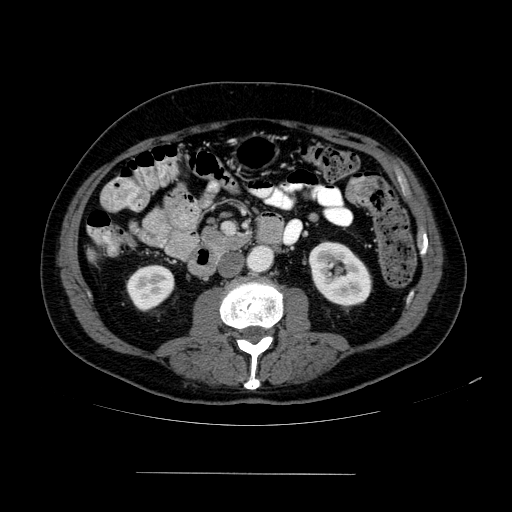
Picture 1: Axial slice of a contrast-enhanced CT, soft-tissue window (W 400, L 90).
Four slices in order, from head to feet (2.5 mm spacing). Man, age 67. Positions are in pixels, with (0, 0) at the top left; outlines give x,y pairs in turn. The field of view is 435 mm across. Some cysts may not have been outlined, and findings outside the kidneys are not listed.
The picture shows the right kidney, 42 mm in long axis, mean 195 HU; outline (156,265,169,269,173,276,173,289,169,296,159,304,149,309,141,310,132,303,127,290,127,283,130,277,138,269). The left kidney is seen (63 × 44 mm); outline (325,242,344,245,363,262,371,282,371,289,365,301,350,305,336,304,321,294,313,282,309,263,313,247).
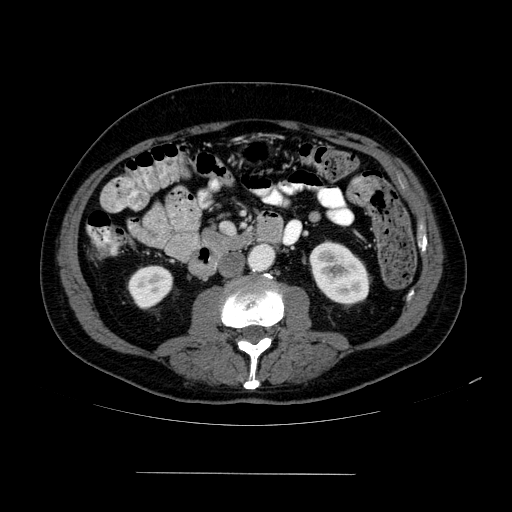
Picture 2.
The right kidney is seen (40 mm in long axis, about 200 HU); outline (157,266,168,270,172,278,169,293,160,302,147,308,141,308,136,305,128,288,128,283,132,274,140,268). Left kidney: 61 × 42 mm; outline (325,242,343,245,362,262,368,279,368,292,364,300,342,304,321,292,313,277,310,254,316,245).
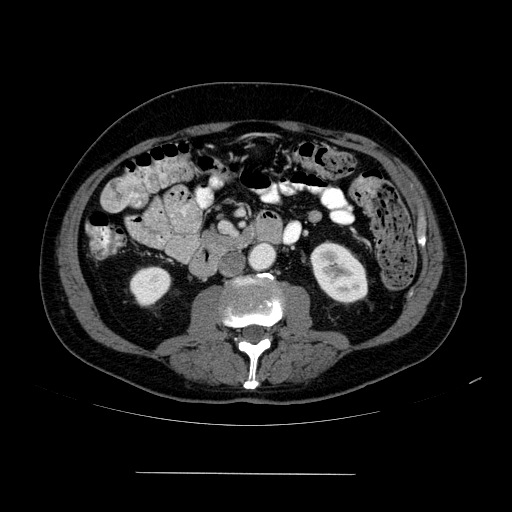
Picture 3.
Right kidney: 37 mm in long axis, averaging 210 HU; outline (156,267,167,271,170,281,169,288,166,293,152,304,142,305,138,304,130,288,132,275,143,268). Left kidney: 60 × 39 mm; outline (323,243,332,243,349,250,365,270,367,289,365,297,351,302,342,302,329,297,313,273,311,255,313,249).
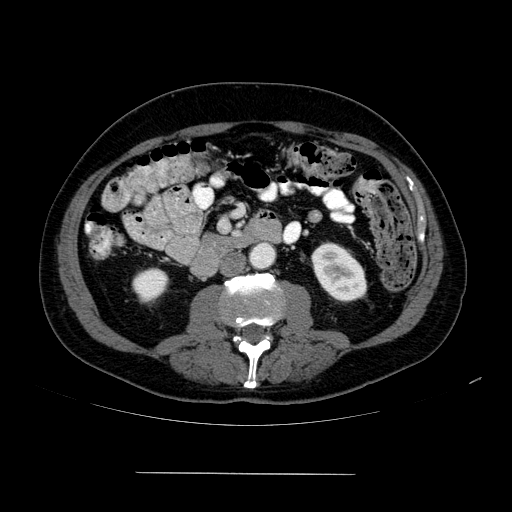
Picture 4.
The picture shows the right kidney, 33 mm in long axis, mean 195 HU; outline (150,268,160,269,168,277,166,289,152,301,145,303,140,302,132,289,133,278,140,272). Left kidney: 58 × 37 mm; outline (332,243,350,253,363,269,366,285,365,295,349,301,331,297,321,286,314,272,312,256,315,249,320,245).